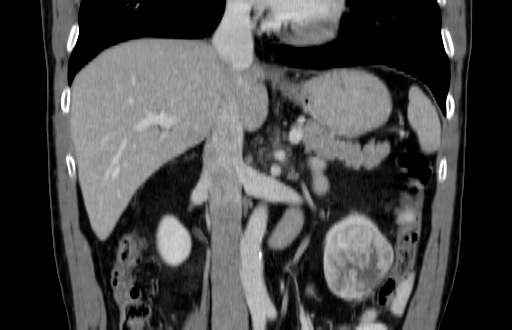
Coronal reformat of a contrast-enhanced CT, soft-tissue window (W 400, L 90).
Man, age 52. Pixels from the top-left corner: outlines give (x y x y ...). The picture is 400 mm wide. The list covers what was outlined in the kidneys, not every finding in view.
Right kidney: 4.2 × 2.8 cm, averaging 190 HU; outline (163 215 174 215 186 227 191 237 189 255 179 265 167 265 162 261 157 252 157 225). The picture shows the left kidney, about 155 HU; outline (349 212 364 212 372 218 378 228 376 229 368 223 350 223 338 231 332 245 324 251 324 238 326 231). The picture shows a tumor in the left kidney, 6.2 × 5.3 cm, about 110 HU; outline (350 224 367 224 384 234 391 243 394 262 382 283 359 300 345 300 332 293 326 284 323 256 325 250 334 243 338 231).
Pathology of the tumor in the left kidney: renal cell carcinoma of the clear cell type.